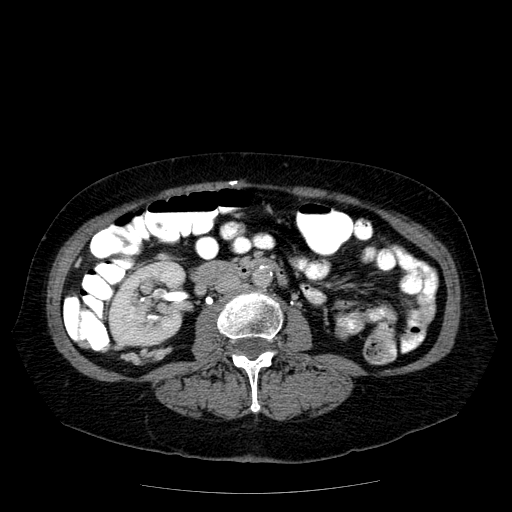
Picture 1: Axial slice of a delayed-phase CT, soft-tissue window.
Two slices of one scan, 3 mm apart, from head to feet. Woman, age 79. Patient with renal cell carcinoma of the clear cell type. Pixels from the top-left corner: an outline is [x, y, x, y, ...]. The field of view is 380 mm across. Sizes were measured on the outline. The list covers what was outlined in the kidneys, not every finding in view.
- Right kidney: 7.5 × 5.4 cm; outline [156, 262, 171, 262, 180, 265, 184, 272, 184, 280, 180, 293, 182, 319, 177, 331, 157, 345, 123, 346, 116, 344, 110, 330, 109, 311, 119, 286, 143, 266]
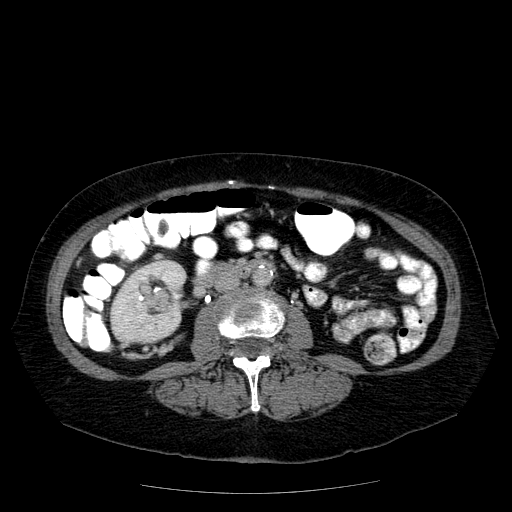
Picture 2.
- Right kidney: 7.3 × 5.3 cm; outline [166, 260, 179, 264, 186, 277, 181, 296, 181, 319, 177, 329, 167, 337, 154, 343, 128, 343, 119, 341, 111, 329, 110, 309, 115, 294, 125, 278, 135, 270, 153, 262]